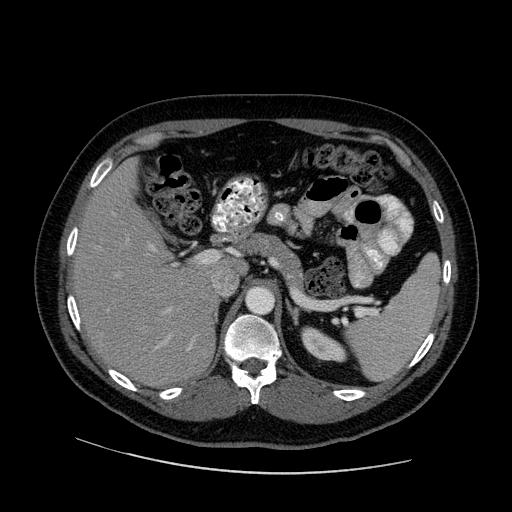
Axial slice of a contrast-enhanced CT, soft-tissue window.
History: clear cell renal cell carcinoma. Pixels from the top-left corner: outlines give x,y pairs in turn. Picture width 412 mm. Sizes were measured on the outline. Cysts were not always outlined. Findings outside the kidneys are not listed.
[{"finding": "left kidney", "details": "43 × 20 mm", "outline": "(307,326,312,327,334,339,345,350,346,359,340,362,324,360,311,354,304,346,301,338,302,328)"}]